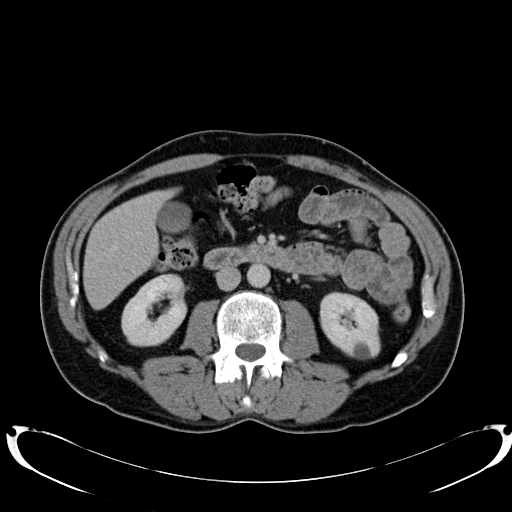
Picture 1: Axial slice of a contrast-enhanced CT (venous phase), soft-tissue window (W 350, L 50).
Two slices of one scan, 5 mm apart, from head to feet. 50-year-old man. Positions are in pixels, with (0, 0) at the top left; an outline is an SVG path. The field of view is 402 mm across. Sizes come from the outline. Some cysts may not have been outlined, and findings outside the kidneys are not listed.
- Right kidney: 67 × 44 mm, mean 120 HU; outline M161 274H177L185 288L183 297L186 305V313L179 327L158 345L137 346L129 343L121 328V315L125 304L148 280Z
- Left kidney: 62 × 43 mm, mean 115 HU; outline M333 291L350 293L365 300L374 309L378 319L380 344L376 355L370 357V348L363 341L354 344L352 356L331 344L321 328L319 318L320 303L324 295Z
- Cyst in the lower pole of the left kidney: 16 × 14 mm, averaging 10 HU; outline M359 342L366 343L370 351L369 357L359 358L353 356L352 351L354 344Z
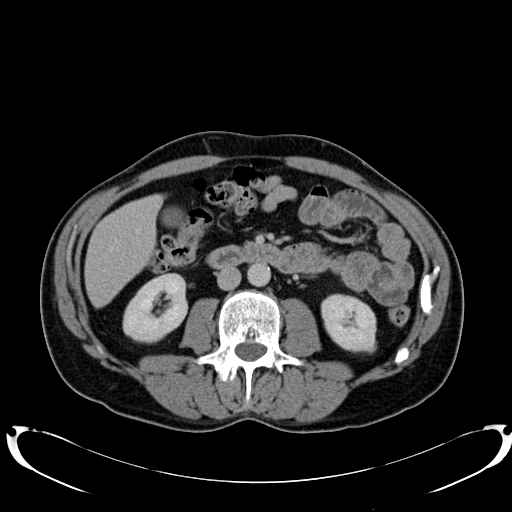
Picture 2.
- Right kidney: 64 mm in long axis, about 120 HU; outline M165 273L181 275L185 283L187 310L181 325L154 343L137 342L125 335L122 328L124 310L139 288Z
- Left kidney: 57 × 40 mm, mean 120 HU; outline M334 293L351 295L373 310L376 322V347L374 352L348 351L331 340L321 315V303L326 296Z